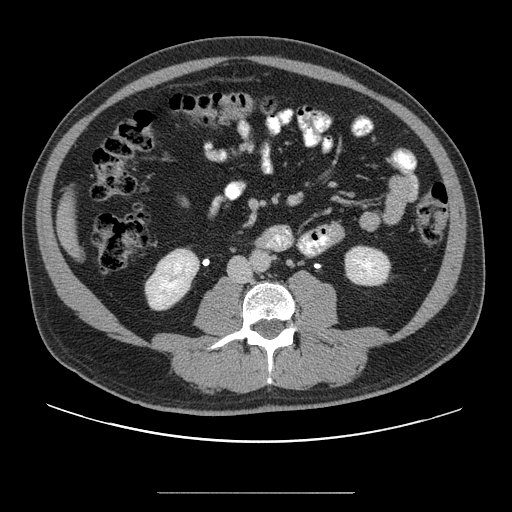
Axial slice of a contrast-enhanced CT, soft-tissue window (W 400, L 40).
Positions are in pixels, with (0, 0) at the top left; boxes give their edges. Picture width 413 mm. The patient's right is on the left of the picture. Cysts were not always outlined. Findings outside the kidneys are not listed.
The picture shows the right kidney, 5.8 cm in long axis, mean 160 HU; box (left=144, top=248, right=199, bottom=311). Left kidney: 4.1 × 3.4 cm, averaging 155 HU; box (left=344, top=245, right=390, bottom=285).